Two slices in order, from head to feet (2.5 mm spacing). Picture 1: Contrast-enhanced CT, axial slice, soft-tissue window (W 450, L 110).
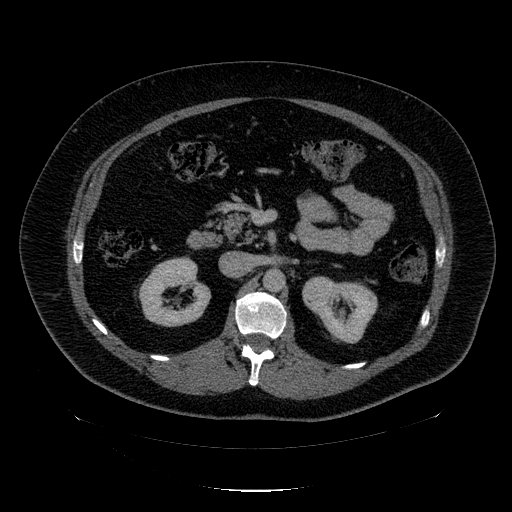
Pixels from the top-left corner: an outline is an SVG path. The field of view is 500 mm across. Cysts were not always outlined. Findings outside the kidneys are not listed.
[{"finding": "right kidney", "details": "74 × 66 mm", "outline": "M176 257H188L196 264L197 280L210 291L209 302L202 316L179 326H161L146 319L138 296L141 284L156 265Z"}, {"finding": "left renal mass", "details": "36 mm in long axis", "outline": "M312 277H326L332 284V296L326 306L319 309H310L303 301V286L307 280Z"}, {"finding": "left kidney", "outline": "M327 277L338 283L358 282L375 294L377 307L357 342H343L331 336L311 310L326 306L332 296L333 284Z"}]
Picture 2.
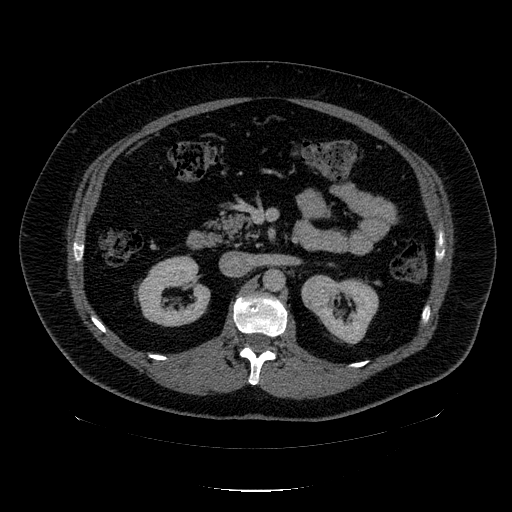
[{"finding": "right kidney", "details": "75 × 69 mm", "outline": "M188 256L198 267L199 282L210 290L206 312L193 322L179 326H163L145 318L137 293L151 267L171 257Z"}, {"finding": "left renal mass", "details": "37 mm in long axis", "outline": "M315 275H324L332 279L336 292L327 306L314 310L309 309L303 303L301 296V289L303 284L310 277Z"}, {"finding": "left kidney", "outline": "M332 279L362 280L375 290L378 296L377 310L364 336L353 344L334 336L311 310L322 308L330 303L337 291Z"}]
The left renal mass proved to be clear cell renal cell carcinoma.